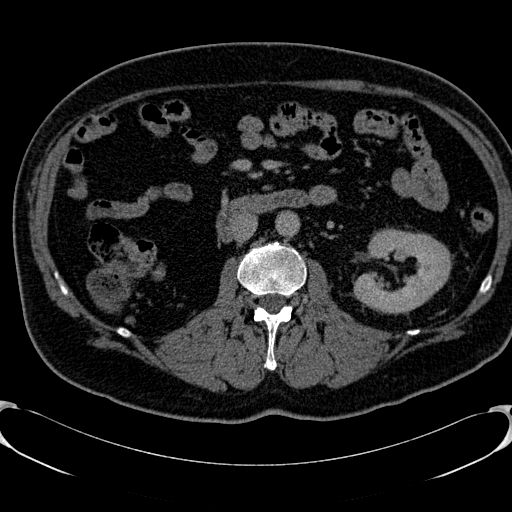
Picture 1: Axial slice of a venous-phase CT, soft-tissue window.
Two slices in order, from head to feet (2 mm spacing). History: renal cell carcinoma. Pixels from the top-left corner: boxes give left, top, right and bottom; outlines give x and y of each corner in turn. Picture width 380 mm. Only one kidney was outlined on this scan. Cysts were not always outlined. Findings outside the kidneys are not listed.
| Finding | Details | Position |
|---|---|---|
| Left kidney (part 1 of 2) | – | <box>385 264 397 274</box> |
| Left kidney (part 2 of 2) | 78 × 64 mm | <outline>384 228 429 234 450 253 451 268 446 283 427 300 407 312 378 311 365 305 354 295 355 281 366 272 376 272 382 276 393 290 403 285 404 275 415 272 416 259 412 256 403 261 394 260 391 253 386 261 382 258 367 259 372 235</outline> |
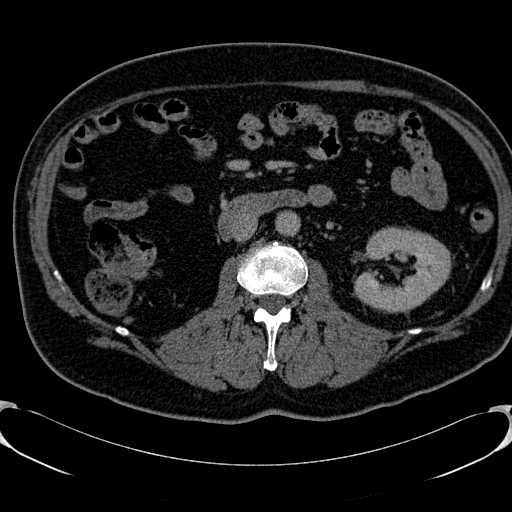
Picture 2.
| Finding | Details | Position |
|---|---|---|
| Left kidney (part 1 of 2) | – | <outline>388 265 394 266 400 269 398 278 396 277</outline> |
| Left kidney (part 2 of 2) | 78 mm in long axis | <outline>385 227 411 229 432 235 450 253 451 269 444 284 419 305 404 312 386 312 365 304 354 292 354 283 357 277 369 269 376 270 382 275 381 282 395 287 401 285 405 276 414 272 412 267 416 260 413 256 408 257 403 262 395 259 391 253 388 260 366 258 365 255 369 238 375 231</outline> |